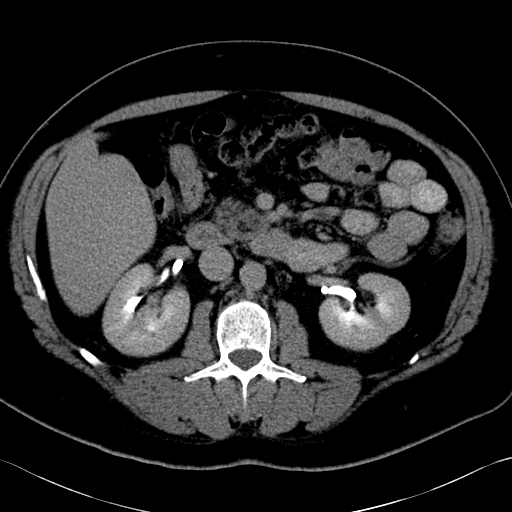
Picture 1: Axial slice of a delayed-phase CT, soft-tissue window (W 300, L 70).
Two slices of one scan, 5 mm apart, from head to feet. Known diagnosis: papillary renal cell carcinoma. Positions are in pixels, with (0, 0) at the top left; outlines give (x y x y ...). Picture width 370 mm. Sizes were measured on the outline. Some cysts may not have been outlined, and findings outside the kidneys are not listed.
FINDINGS:
1. Right kidney: 70 mm in long axis; outline (144 263 154 268 159 265 161 266 158 273 166 270 169 276 150 292 161 290 164 293 175 282 185 285 190 302 186 327 180 338 162 352 148 356 121 353 109 344 103 332 102 319 106 301 116 282 132 267).
2. The picture shows the left kidney, 68 × 53 mm; outline (370 272 379 273 403 283 410 301 408 319 403 328 390 335 383 344 363 351 354 350 335 344 326 335 319 320 319 308 326 294 334 288 350 283 356 293 355 306 360 312 358 303 365 304 372 300 373 297 368 293 363 295 358 289 357 280 359 275).
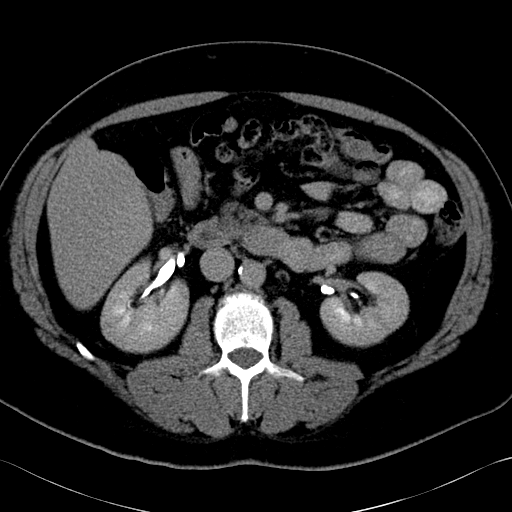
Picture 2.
FINDINGS:
1. The right kidney is seen (71 mm in long axis); outline (149 256 153 264 159 259 174 269 170 279 174 276 184 279 189 292 189 305 183 327 166 346 147 353 135 353 118 348 105 338 100 318 114 282 140 258).
2. The picture shows the left kidney, 66 × 53 mm; outline (368 271 382 272 398 280 408 298 407 317 399 328 378 343 364 347 347 345 334 338 324 326 320 316 321 304 328 294 347 280 355 280 357 274).